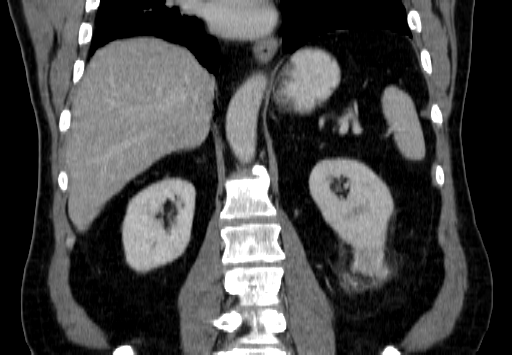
Contrast-enhanced CT (venous phase), coronal reformat, soft-tissue window.
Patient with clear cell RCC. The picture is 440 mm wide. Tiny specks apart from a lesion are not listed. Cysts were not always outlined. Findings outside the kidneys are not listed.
The right kidney is seen (9.0 cm in long axis). The picture shows the left kidney, 9.8 cm in long axis. Outer part of the mass in the left kidney: 3.8 × 2.9 cm.